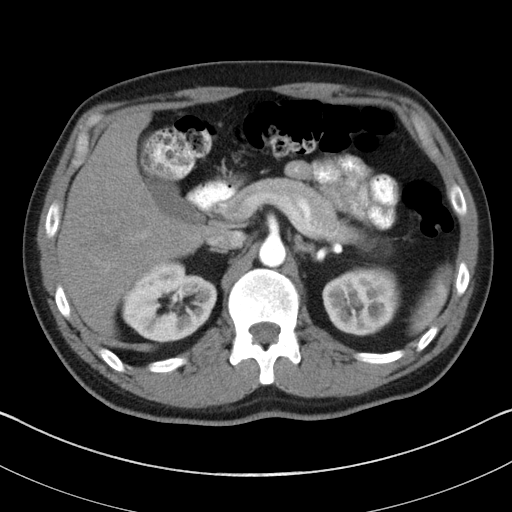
TECHNIQUE: Arterial-phase CT, axial slice, soft-tissue window (W 400, L 50).
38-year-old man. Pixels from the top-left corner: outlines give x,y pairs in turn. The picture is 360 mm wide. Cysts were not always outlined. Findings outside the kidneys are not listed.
FINDINGS:
1. The right kidney is seen (69 mm in long axis); outline (179,262,187,273,201,276,212,283,217,298,208,319,190,335,170,341,146,338,124,320,124,296,136,280,156,264).
2. The picture shows the left kidney, 55 mm in long axis; outline (359,268,385,270,395,277,399,294,394,316,378,331,357,335,338,329,328,317,323,304,322,291,325,285,343,273).